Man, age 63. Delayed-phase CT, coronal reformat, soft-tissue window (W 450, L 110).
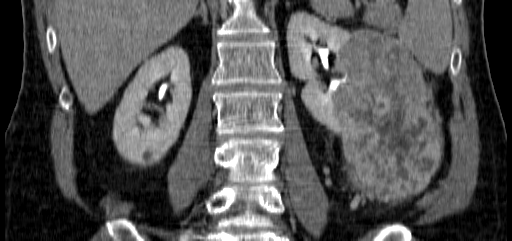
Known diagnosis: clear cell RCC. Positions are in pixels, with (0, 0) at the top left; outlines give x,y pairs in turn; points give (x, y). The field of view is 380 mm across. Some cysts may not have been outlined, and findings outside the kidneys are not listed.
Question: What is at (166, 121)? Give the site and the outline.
Answer: Right kidney, 9.4 × 5.0 cm, averaging 155 HU; outline (172,45,177,45,185,50,190,68,191,97,186,116,176,140,158,161,145,165,131,163,119,153,114,143,113,120,127,85,144,61).
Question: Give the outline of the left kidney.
Answer: Outline (299,10,349,31,347,39,336,53,336,68,344,75,346,81,343,86,333,91,330,95,333,123,330,129,316,121,301,98,301,89,304,83,293,76,290,70,286,31,290,16).
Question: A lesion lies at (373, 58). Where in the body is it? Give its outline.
Answer: Mass in the left kidney, 13.4 cm in long axis, averaging 80 HU; outline (360,28,376,28,391,34,406,46,422,69,424,80,431,89,431,97,427,106,440,117,443,153,439,167,423,191,395,204,370,199,351,185,344,168,346,160,342,140,331,130,334,123,331,95,333,91,343,86,347,81,344,75,336,68,336,53,350,32).